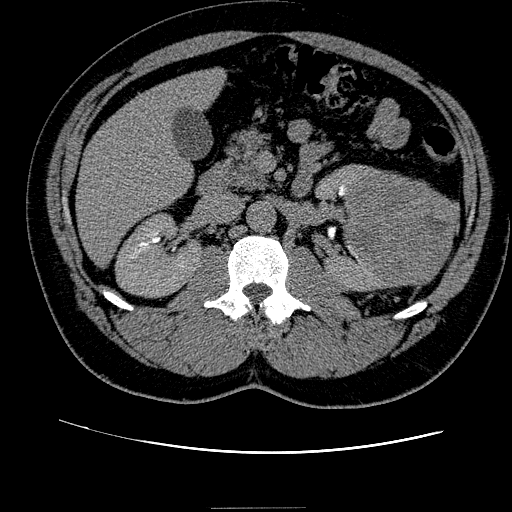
Picture 1: Contrast-enhanced CT (delayed phase), axial slice, soft-tissue window (W 300, L 70), mean of 5 thin slices.
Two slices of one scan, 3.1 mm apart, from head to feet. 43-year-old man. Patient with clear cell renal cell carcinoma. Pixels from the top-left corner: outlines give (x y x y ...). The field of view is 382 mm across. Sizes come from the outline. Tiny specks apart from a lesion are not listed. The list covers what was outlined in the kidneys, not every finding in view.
FINDINGS:
1. The right kidney is seen (69 × 58 mm, mean 85 HU); outline (166 213 199 240 201 247 199 264 190 278 169 295 147 298 122 290 116 278 115 266 119 251 139 224 153 215).
2. Left kidney (part 1 of 2): outline (352 164 364 166 345 185 342 197 338 198 335 203 342 206 345 211 345 221 342 227 336 220 319 222 316 209 320 200 315 194 319 182 344 166).
3. The picture shows the left kidney (part 2 of 2), about 75 HU; outline (337 225 335 241 348 254 350 253 345 245 347 245 363 271 380 283 383 289 367 292 344 290 328 275 324 266 326 255 322 245 327 226).
4. Tumor in the left kidney: 99 mm in long axis, averaging 60 HU; outline (365 166 424 180 434 190 458 204 458 227 448 257 427 283 383 287 363 271 345 243 345 186).
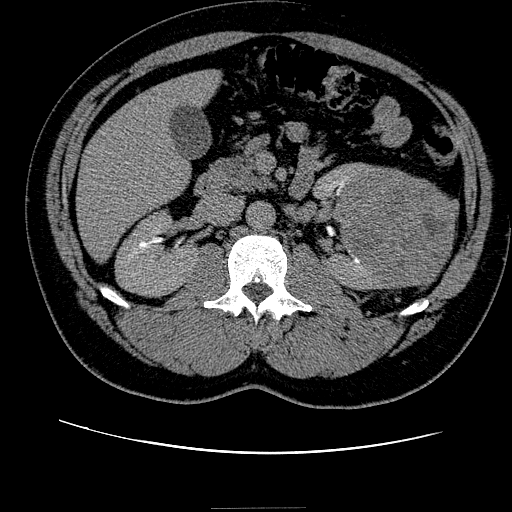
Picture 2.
FINDINGS:
1. The picture shows the right kidney, 67 mm in long axis, about 85 HU; outline (165 210 184 228 166 238 164 245 171 247 181 235 192 238 198 248 196 265 187 280 169 294 146 297 129 292 116 279 115 262 118 250 142 219).
2. Left kidney: outline (348 163 362 164 338 193 339 223 330 223 339 239 335 236 332 239 334 244 341 241 345 253 355 259 360 270 379 289 350 289 329 274 325 263 327 254 324 240 328 235 327 223 319 221 316 216 315 207 320 201 314 196 313 188 323 175).
3. Tumor in the left kidney: 103 × 89 mm, averaging 55 HU; outline (363 164 397 169 413 177 423 178 457 201 455 234 449 257 435 279 429 284 380 289 360 270 355 259 348 254 340 240 337 211 338 193 344 182).